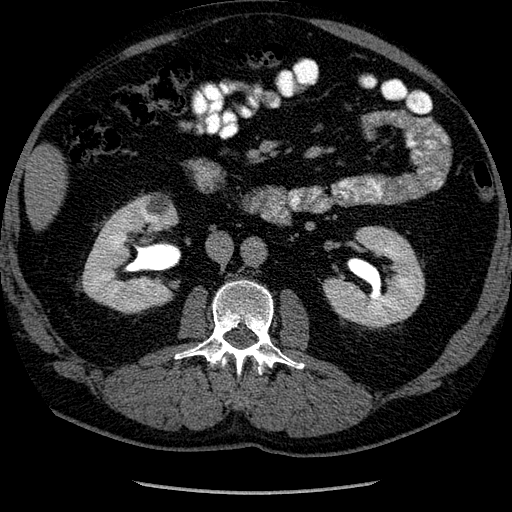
Contrast-enhanced CT (delayed phase), axial slice, soft-tissue window (W 450, L 110).
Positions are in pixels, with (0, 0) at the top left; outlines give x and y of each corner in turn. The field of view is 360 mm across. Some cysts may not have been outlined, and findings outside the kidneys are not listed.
- Right kidney: 90 mm in long axis; <outline>149 193 144 207 147 213 162 215 172 202 178 216 178 223 170 230 160 231 154 240 156 242 163 239 175 245 164 254 166 260 175 265 161 274 170 280 173 296 169 302 137 314 126 314 88 297 82 289 81 276 86 258 103 221 130 200</outline>
- Cyst in the right kidney: 20 × 17 mm; <outline>159 192 169 196 171 203 169 208 162 215 150 214 146 211 145 207 150 193</outline>
- Left kidney: 73 × 72 mm; <outline>365 226 382 226 394 230 404 237 412 247 425 279 425 293 413 314 402 321 382 327 368 327 341 318 326 299 322 287 326 277 336 275 334 269 335 266 349 281 367 292 369 291 369 285 353 275 346 266 347 259 353 256 363 258 378 267 383 282 387 273 383 267 388 265 388 259 384 256 374 256 370 252 358 252 351 245 356 230</outline>